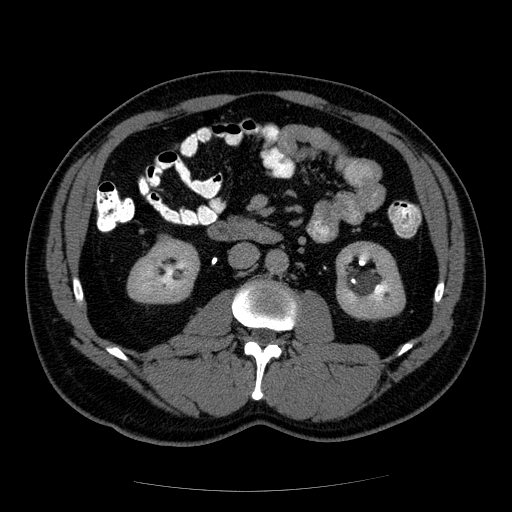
Picture 1: Axial slice of a contrast-enhanced CT (delayed phase), soft-tissue window (W 450, L 110).
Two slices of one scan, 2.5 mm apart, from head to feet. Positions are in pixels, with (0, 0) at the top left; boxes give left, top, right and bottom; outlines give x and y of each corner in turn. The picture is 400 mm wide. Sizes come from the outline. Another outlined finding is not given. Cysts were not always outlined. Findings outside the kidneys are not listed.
- Right kidney: 64 mm in long axis, about 135 HU; <outline>173 238 194 246 198 253 200 267 188 298 174 303 148 304 128 296 127 280 134 263 155 245 166 245</outline>
- Edge of the mass in the right kidney: 14 × 11 mm; <outline>161 233 170 235 171 239 166 245 157 246 157 236</outline>
- Cyst in the left kidney: 13 × 9 mm, about 15 HU; <outline>366 274 369 286 361 289 359 284 360 276</outline>
- Left kidney: 67 × 56 mm, averaging 130 HU; <outline>357 241 368 241 379 244 392 255 405 296 404 306 397 315 374 321 359 320 349 316 340 306 335 293 337 276 335 261 342 249</outline>
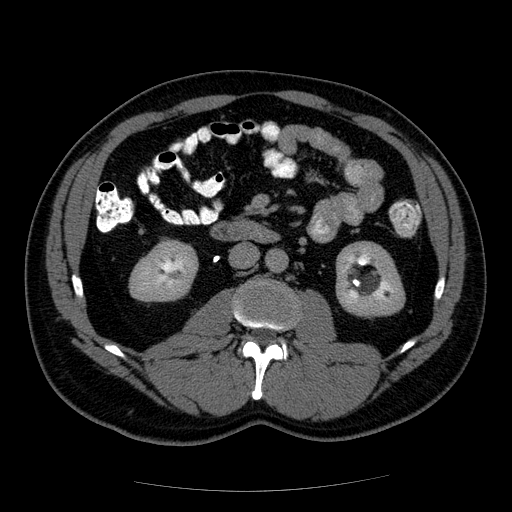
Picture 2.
- Right kidney: 62 × 46 mm, averaging 145 HU; <outline>172 239 193 247 199 264 191 287 183 298 173 301 146 302 134 299 130 295 128 284 134 265 158 242</outline>
- Outer part of the mass in the right kidney: 7 × 4 mm; <box>160 237 168 241</box>
- Edge of the cyst in the left kidney: 9 mm in long axis; <box>362 276 369 285</box>
- Left kidney: 66 × 56 mm, about 135 HU; <outline>357 241 369 241 390 253 405 295 403 306 397 313 364 318 342 308 335 291 335 264 342 249</outline>
- Cyst in the lower pole of the left kidney: 5 mm in long axis; <box>384 291 389 296</box>